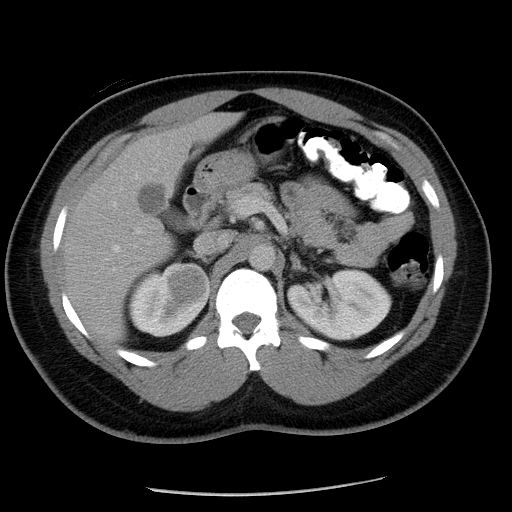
Picture 1: Axial slice of a venous-phase CT, soft-tissue window (W 360, L 60).
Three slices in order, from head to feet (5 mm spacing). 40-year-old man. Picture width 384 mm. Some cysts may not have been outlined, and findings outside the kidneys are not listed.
FINDINGS:
1. The picture shows the right kidney, about 130 HU.
2. Mass in the upper pole of the right kidney: 3.0 cm in long axis, averaging 65 HU.
3. The picture shows the left kidney, 7.9 × 5.4 cm, about 130 HU.
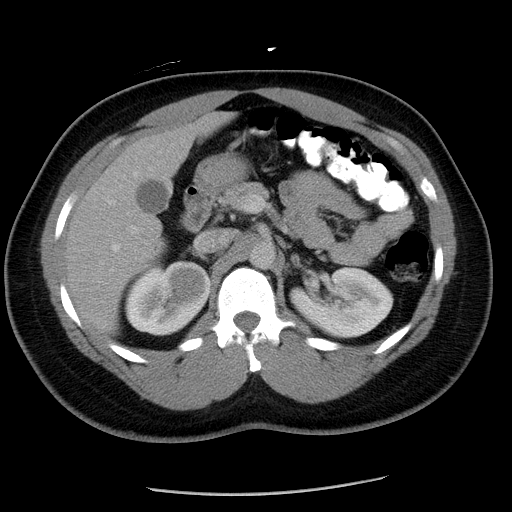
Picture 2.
FINDINGS:
1. The picture shows the right kidney, 6.9 × 5.1 cm.
2. The picture shows a mass in the upper pole of the right kidney, 2.7 cm in long axis, about 60 HU.
3. Left kidney: 7.8 cm in long axis, mean 120 HU.
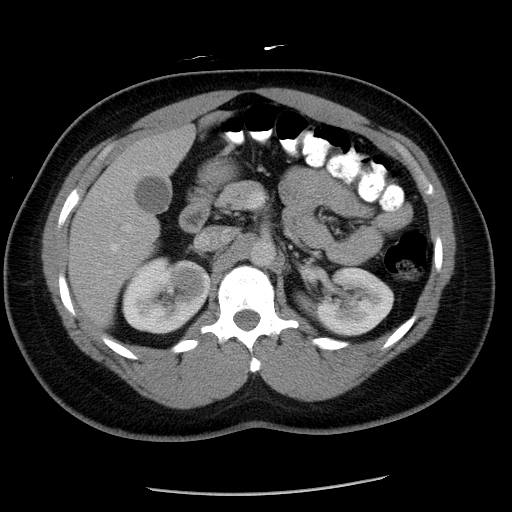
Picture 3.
FINDINGS:
1. The picture shows the right kidney, 7.1 × 5.4 cm.
2. Edge of the mass in the upper pole of the right kidney: 1.7 cm in long axis.
3. The left kidney is seen (7.3 × 5.1 cm).
IMPRESSION: Tissue diagnosis of the mass in the upper pole of the right kidney: papillary RCC.